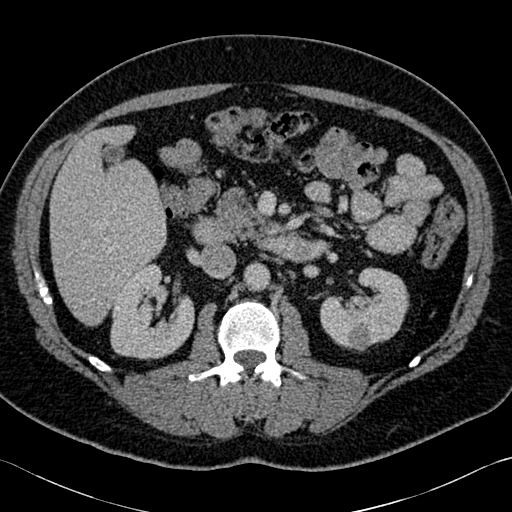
Picture 1: Contrast-enhanced CT, axial slice, soft-tissue window (W 350, L 50).
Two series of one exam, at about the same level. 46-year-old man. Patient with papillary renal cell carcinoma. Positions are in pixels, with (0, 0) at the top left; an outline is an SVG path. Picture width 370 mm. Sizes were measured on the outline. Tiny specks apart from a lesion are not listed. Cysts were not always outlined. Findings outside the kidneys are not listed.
The picture shows the right kidney, 7.0 × 5.9 cm, mean 95 HU; outline M148 265H156L161 271L160 284L166 286L167 294L159 314H154L150 325L154 326L162 319L168 320L175 306L173 295L175 291L189 296L192 301V328L180 347L164 356L139 358L119 354L113 349L110 338L112 312L117 295L136 272Z. A left renal mass is seen (2.1 × 1.8 cm, averaging 45 HU); outline M362 322L367 326L371 335V340L369 346L360 351L351 347L347 335L352 326Z. The left kidney is seen (mean 95 HU); outline M376 268L398 276L403 281L408 295V307L399 330L387 339L370 345L371 335L367 325L361 321L352 326L347 334L351 348L336 344L321 322L320 310L325 298L335 296L346 307L365 306L376 299L377 295L371 288L359 282V274L363 269Z.
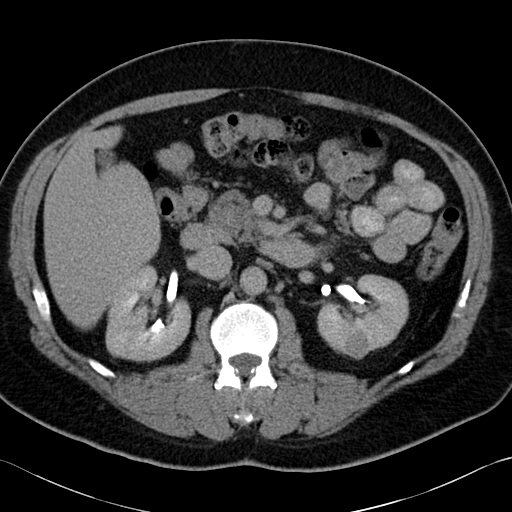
Picture 2: Axial slice of a delayed-phase CT, soft-tissue window (W 350, L 50).
Right kidney: 7.2 × 6.1 cm, averaging 95 HU; outline M150 265L156 270L159 277H163L165 280L161 288L162 301L156 316L163 320L165 317V295L169 284L176 288L177 296L184 297L189 305L188 333L180 346L158 359L137 361L113 356L106 345L107 313L110 303L120 287L138 268Z. Left renal mass: 2.2 × 1.7 cm, about 50 HU; outline M355 329L364 330L368 341L367 352L359 358H355L349 355L345 351L344 347L347 334L350 331Z. Left kidney: 6.9 × 5.4 cm, about 120 HU; outline M365 274L379 275L400 283L407 296L408 316L388 345L368 351L366 332L356 328L349 331L344 339L347 354L337 352L329 346L318 330L317 318L322 301L328 298L347 307L346 300L336 292L338 285L349 283L354 286L355 281Z.
The left renal mass measures 45 HU on picture 1 and 50 HU on picture 2 (delayed phase).